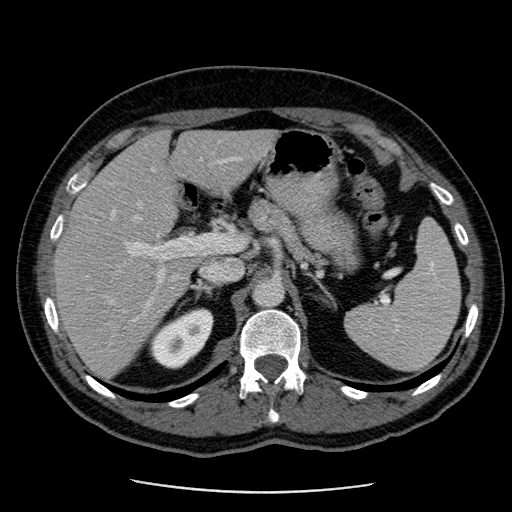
Picture 1: Contrast-enhanced CT, axial slice, soft-tissue window.
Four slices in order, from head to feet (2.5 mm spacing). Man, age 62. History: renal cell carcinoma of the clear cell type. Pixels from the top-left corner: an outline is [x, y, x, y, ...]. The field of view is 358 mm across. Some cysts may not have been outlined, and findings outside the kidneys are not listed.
The picture shows the right kidney, 5.2 × 3.1 cm; outline [204, 308, 210, 311, 213, 320, 210, 334, 203, 348, 188, 363, 178, 368, 168, 368, 153, 359, 150, 343, 164, 324, 194, 309].
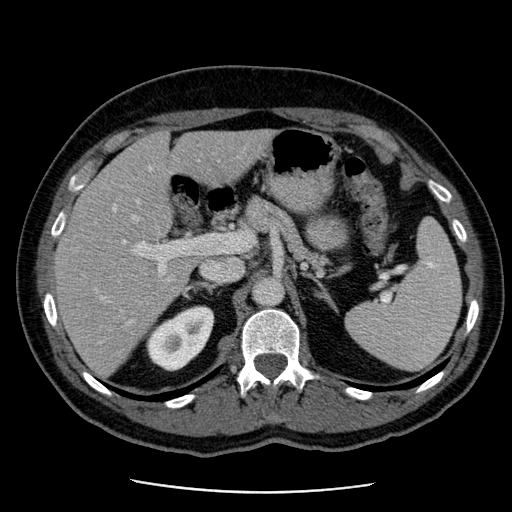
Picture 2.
Right kidney: 5.5 × 3.4 cm; outline [195, 306, 205, 306, 212, 310, 213, 323, 203, 349, 186, 366, 167, 370, 152, 363, 147, 351, 147, 342, 154, 328, 179, 312].
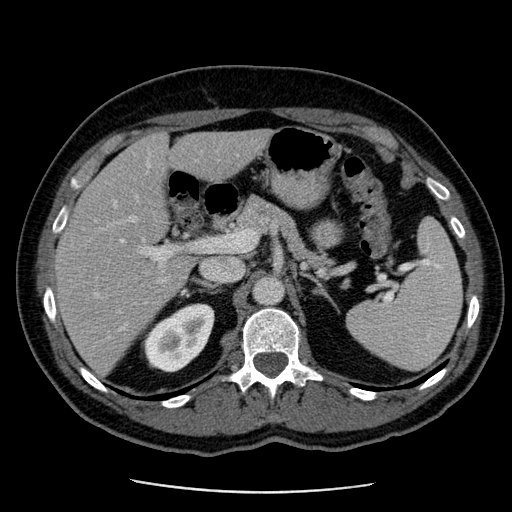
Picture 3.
The picture shows the right kidney, 6.0 × 3.6 cm; outline [205, 304, 211, 307, 215, 319, 207, 342, 188, 365, 176, 371, 165, 371, 148, 365, 144, 341, 154, 324, 189, 305].
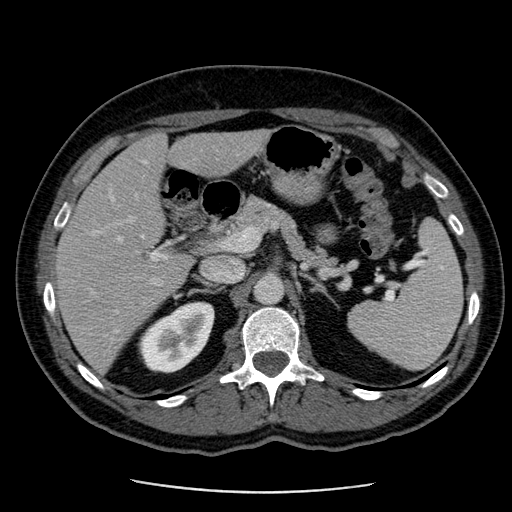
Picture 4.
Right kidney: 6.3 × 3.8 cm; outline [203, 301, 212, 305, 215, 318, 200, 353, 176, 371, 155, 371, 146, 367, 139, 351, 139, 342, 147, 327, 189, 302].